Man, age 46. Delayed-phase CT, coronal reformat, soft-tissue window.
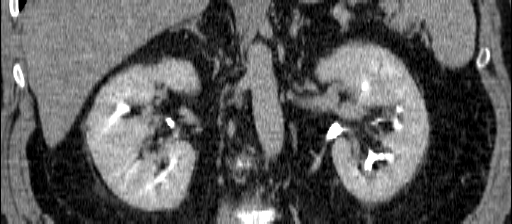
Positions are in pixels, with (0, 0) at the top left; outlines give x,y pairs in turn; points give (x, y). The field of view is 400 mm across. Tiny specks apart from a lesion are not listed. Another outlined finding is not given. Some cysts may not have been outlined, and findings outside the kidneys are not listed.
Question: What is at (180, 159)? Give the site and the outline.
Answer: Right kidney, 12.3 cm in long axis; outline (160,58,183,58,193,64,200,81,199,92,195,95,183,95,168,89,166,97,154,107,158,114,166,115,179,124,182,117,178,110,184,106,188,110,187,120,180,122,181,138,191,144,196,157,186,194,178,207,168,210,143,210,132,207,112,193,93,162,85,141,85,132,90,128,85,119,97,93,114,74,131,64,154,64).
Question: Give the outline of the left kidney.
Answer: Outline (348,42,372,42,388,48,400,58,421,93,428,115,427,146,414,176,388,200,375,204,366,204,354,197,339,178,331,148,338,130,337,122,342,119,335,111,327,84,320,82,315,75,319,58), 12.9 cm in long axis.